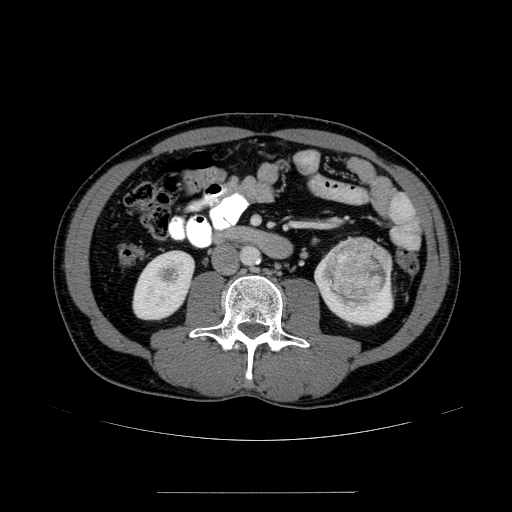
Picture 1: Contrast-enhanced CT, axial slice, soft-tissue window (W 400, L 90).
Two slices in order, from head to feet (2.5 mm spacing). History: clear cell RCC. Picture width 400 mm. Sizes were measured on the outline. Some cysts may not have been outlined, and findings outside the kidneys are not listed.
Right kidney: 6.5 × 4.0 cm. The left kidney is seen. The picture shows a tumor in the left kidney, 5.3 × 4.9 cm.
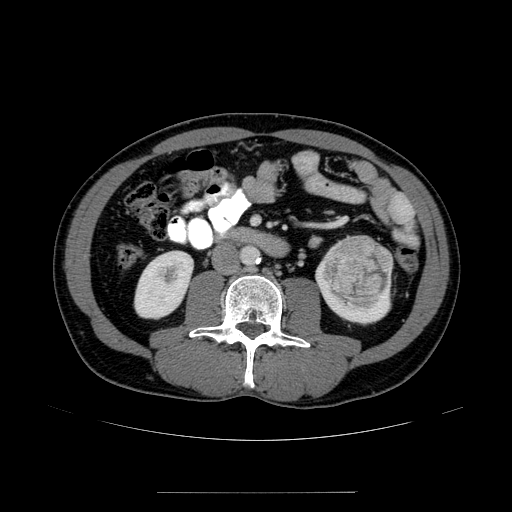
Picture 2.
The right kidney is seen (6.3 cm in long axis). The picture shows the left kidney. A tumor in the left kidney is seen (5.9 × 5.3 cm).